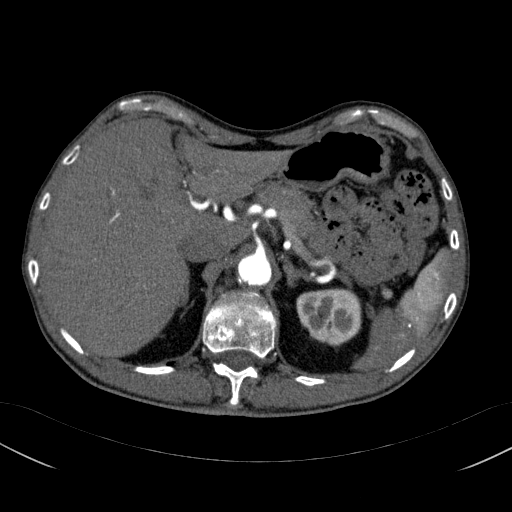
Picture 1: Arterial-phase CT, axial slice, soft-tissue window (W 450, L 110), mean of 3 thin slices.
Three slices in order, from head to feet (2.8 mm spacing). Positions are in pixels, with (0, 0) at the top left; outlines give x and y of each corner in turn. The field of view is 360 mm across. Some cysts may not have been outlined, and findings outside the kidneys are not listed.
Left kidney: 50 × 41 mm; <outline>324 289 350 290 356 295 361 305 361 327 355 336 336 346 311 337 301 323 296 309 296 300 302 293</outline>.
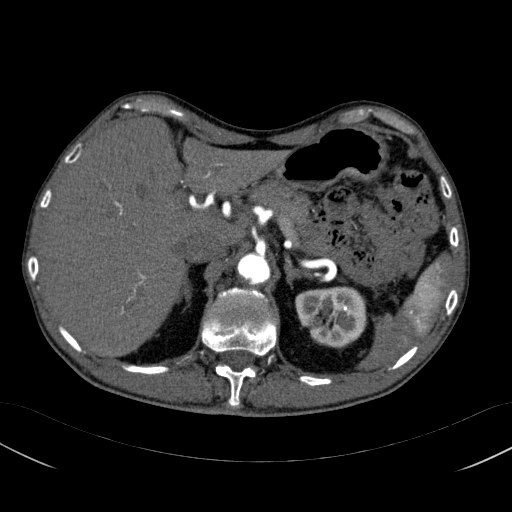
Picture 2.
Left kidney: 54 × 45 mm; <outline>352 288 364 301 366 319 363 331 341 347 324 345 311 338 307 327 301 323 295 307 296 296 307 290</outline>.
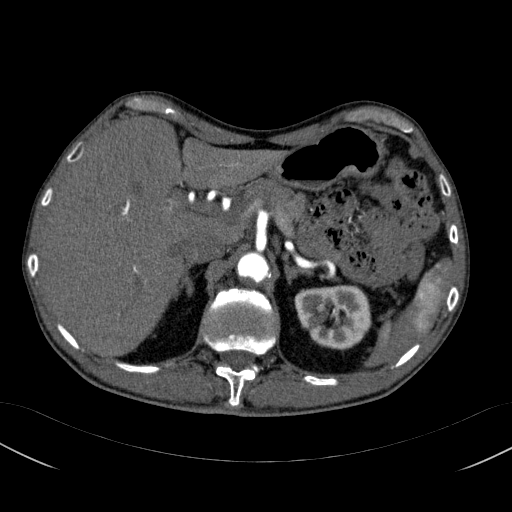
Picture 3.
The picture shows the left kidney, 57 × 47 mm; <outline>354 286 364 292 370 316 368 330 362 339 348 348 322 346 311 339 302 325 294 303 295 294 310 288</outline>.